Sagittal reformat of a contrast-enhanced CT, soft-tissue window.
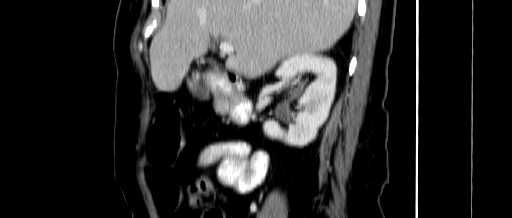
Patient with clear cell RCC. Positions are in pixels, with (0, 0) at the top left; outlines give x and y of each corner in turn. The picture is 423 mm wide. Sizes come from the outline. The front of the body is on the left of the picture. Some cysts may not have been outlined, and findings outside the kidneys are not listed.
FINDINGS: The right kidney is seen (84 mm in long axis); <outline>295 55 322 55 331 58 336 68 335 93 328 117 315 138 303 147 295 147 277 138 270 138 263 133 262 124 269 118 279 120 279 106 288 99 291 89 287 87 276 93 280 80 275 74 282 61</outline>.